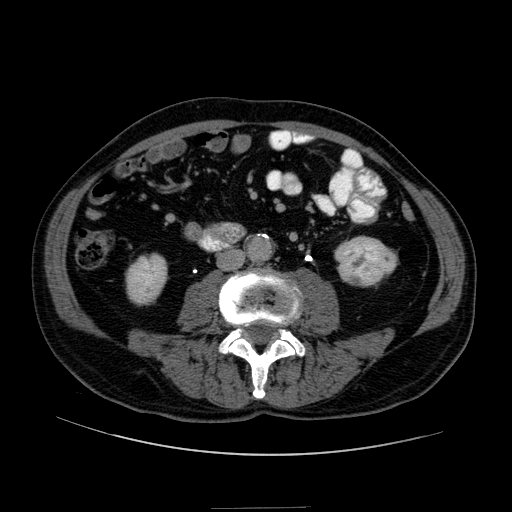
Picture 1: Axial slice of a contrast-enhanced CT, soft-tissue window (W 450, L 110).
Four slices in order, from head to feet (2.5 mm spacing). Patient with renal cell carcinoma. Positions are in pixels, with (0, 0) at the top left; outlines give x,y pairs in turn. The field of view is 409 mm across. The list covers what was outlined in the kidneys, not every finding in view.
| Finding | Details | Position |
|---|---|---|
| Right kidney | 4.7 × 3.3 cm, mean 155 HU | outline (155,252,161,254,167,263,168,278,155,303,136,306,126,295,125,271,140,254) |
| Left kidney | 5.3 cm in long axis, mean 160 HU | outline (358,236,378,239,397,254,397,265,389,277,375,285,357,285,361,278,354,275,351,277,351,284,341,279,333,251,341,242) |
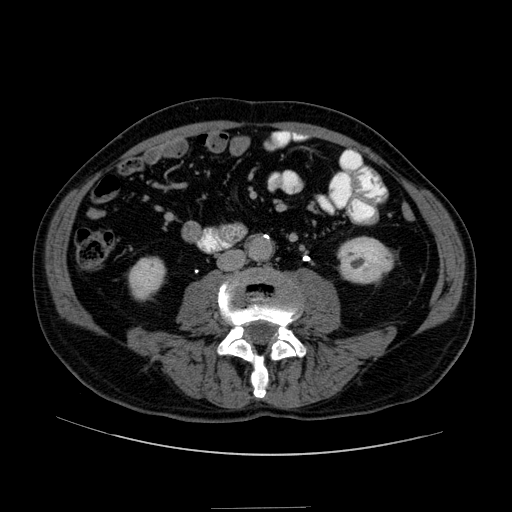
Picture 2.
| Finding | Details | Position |
|---|---|---|
| Right kidney | 4.0 × 2.9 cm, mean 150 HU | outline (145,256,158,256,166,270,164,282,152,299,141,301,134,299,131,296,128,283,129,270,140,258) |
| Left kidney | 4.7 cm in long axis, about 160 HU | outline (361,236,376,239,393,254,393,267,377,283,361,284,346,280,338,269,340,262,336,254,342,243) |
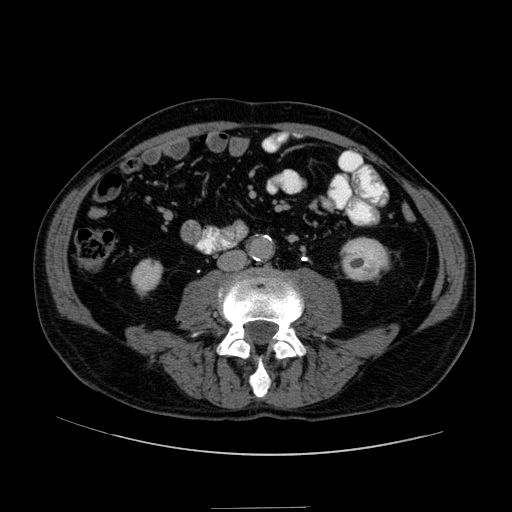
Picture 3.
| Finding | Details | Position |
|---|---|---|
| Right kidney | 3.4 × 2.5 cm, averaging 140 HU | outline (150,258,160,261,163,269,161,281,155,289,141,298,135,292,131,284,132,269,142,259) |
| Left kidney | 4.3 × 3.6 cm, mean 150 HU | outline (361,237,377,239,389,252,391,264,390,268,381,272,380,276,375,280,357,281,346,278,341,266,340,252,347,240) |
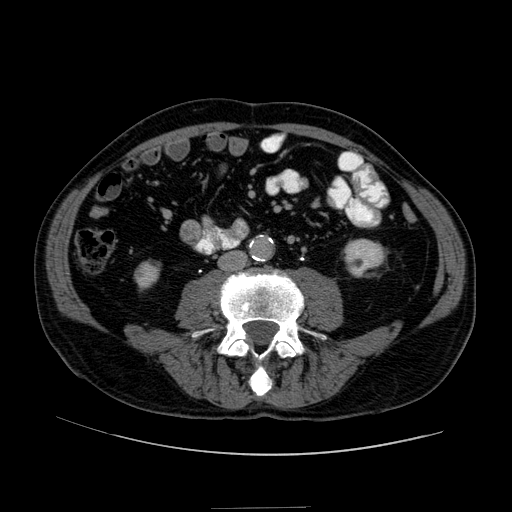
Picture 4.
| Finding | Details | Position |
|---|---|---|
| Right kidney | 3.0 × 2.1 cm, averaging 105 HU | outline (148,259,158,261,161,264,161,269,157,282,144,291,139,292,133,279,134,270,140,262) |
| Left kidney | 3.7 cm in long axis | outline (353,239,369,239,379,242,383,247,386,253,386,263,377,269,376,276,357,278,346,271,342,252,348,241) |